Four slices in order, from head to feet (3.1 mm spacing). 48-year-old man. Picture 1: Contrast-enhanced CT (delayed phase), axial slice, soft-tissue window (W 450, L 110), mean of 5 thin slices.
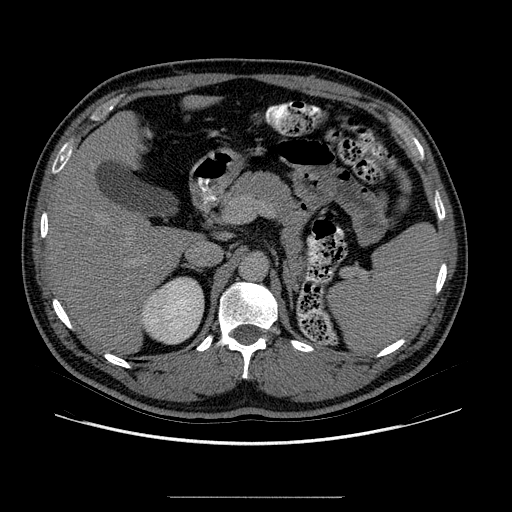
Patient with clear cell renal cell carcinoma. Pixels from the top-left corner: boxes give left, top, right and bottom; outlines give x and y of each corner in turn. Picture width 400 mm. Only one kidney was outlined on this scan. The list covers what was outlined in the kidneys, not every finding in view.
The right kidney is seen (5.7 cm in long axis, mean 180 HU); <outline>179 277 188 277 198 282 203 293 204 309 200 323 191 336 179 343 167 344 157 341 146 332 141 321 143 304 166 283</outline>.
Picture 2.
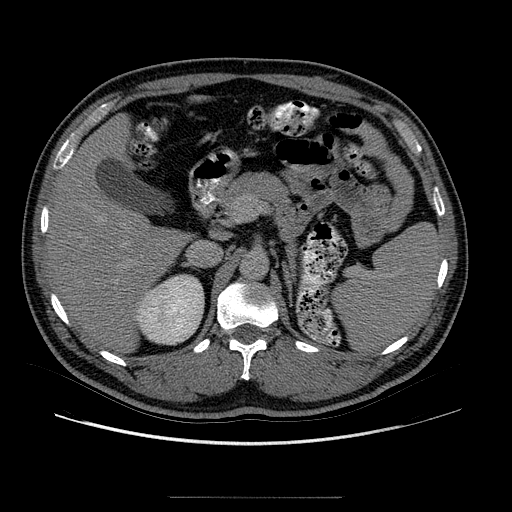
Right kidney: 6.2 × 4.9 cm, mean 180 HU; <outline>186 274 197 277 204 292 204 308 195 332 174 345 157 344 147 339 134 318 136 303 146 291 170 276</outline>.
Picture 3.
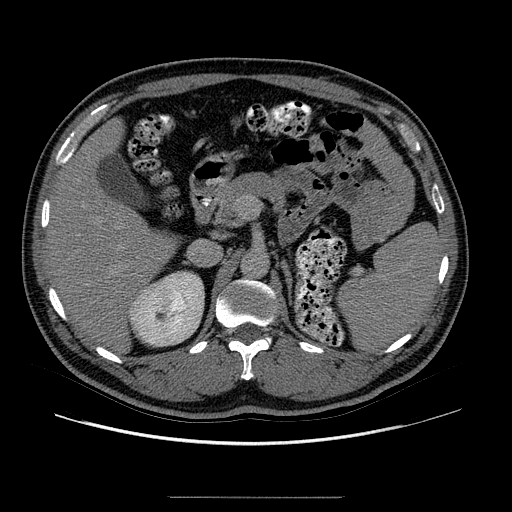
A right renal mass is seen (0.8 × 0.8 cm); <box>156 312 165 320</box>. Right kidney: 6.9 × 5.3 cm, averaging 180 HU; <outline>188 271 200 276 204 286 204 308 195 332 175 345 153 347 141 343 133 331 129 312 137 295 143 288 172 273</outline>.
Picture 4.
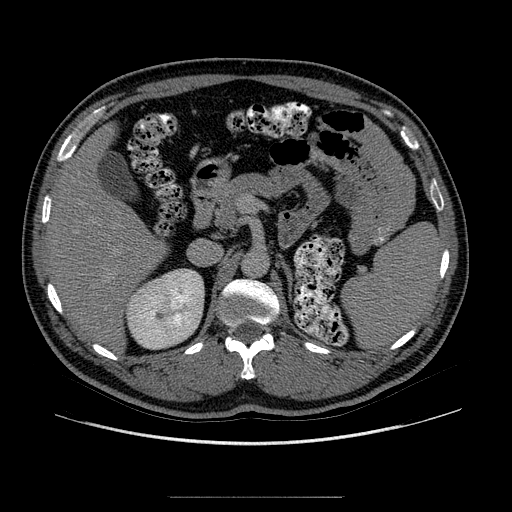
The picture shows a right renal mass, 0.7 × 0.6 cm; <box>156 312 163 319</box>. The right kidney is seen (7.3 × 5.5 cm, mean 180 HU); <outline>177 269 189 269 198 273 204 283 204 305 200 322 193 334 170 347 148 348 137 343 127 319 128 303 133 293 147 282</outline>.